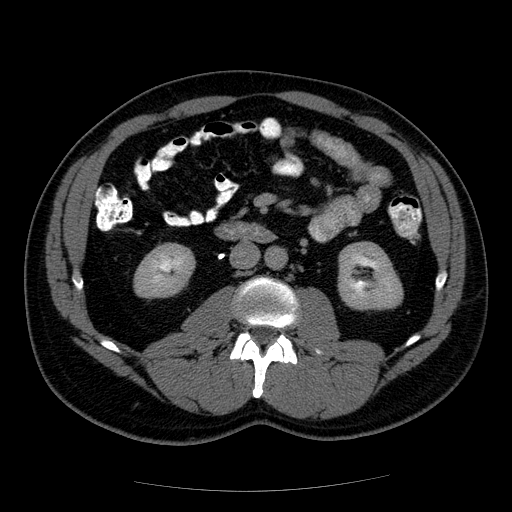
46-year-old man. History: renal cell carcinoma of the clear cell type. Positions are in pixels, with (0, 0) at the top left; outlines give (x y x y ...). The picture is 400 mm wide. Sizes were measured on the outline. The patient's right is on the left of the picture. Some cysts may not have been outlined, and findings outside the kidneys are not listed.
[{"finding": "right kidney", "details": "5.6 × 4.0 cm, averaging 135 HU", "outline": "(167 242 177 243 190 249 196 262 195 268 187 286 180 293 166 298 141 298 134 293 133 275 147 253 157 245)"}, {"finding": "left kidney", "details": "6.2 × 5.1 cm, about 130 HU", "outline": "(369 241 386 252 403 291 399 305 389 309 362 311 350 308 341 300 337 287 338 257 344 247 355 242)"}]
Axial slice of a delayed-phase CT, soft-tissue window (W 450, L 110).